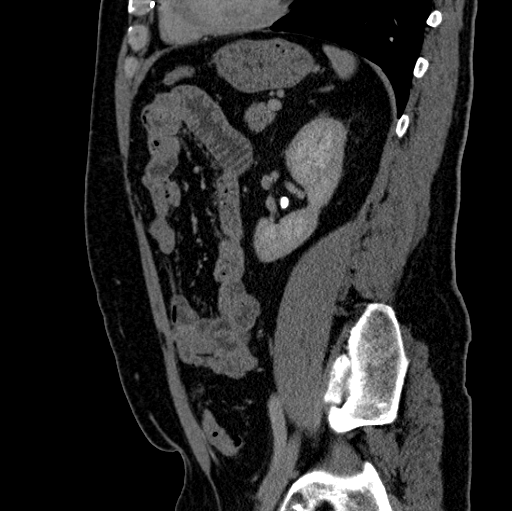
Sagittal reformat of a delayed-phase CT, soft-tissue window.
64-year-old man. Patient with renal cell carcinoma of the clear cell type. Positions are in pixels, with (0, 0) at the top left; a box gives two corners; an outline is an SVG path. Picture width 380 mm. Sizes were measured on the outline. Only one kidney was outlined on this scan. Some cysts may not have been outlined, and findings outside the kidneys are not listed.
- Left kidney (part 1 of 2): box x1=281 y1=199 x2=289 y2=207
- Left kidney (part 2 of 2): outline M327 113L329 117L343 122L348 130L343 169L338 186L327 205L321 208L315 229L303 244L283 257L267 262L261 261L253 244L257 221L261 218L269 217L271 210L275 208L281 218L307 205L305 197H297L287 188L289 182L297 188L300 186L286 167L284 152L302 125L315 116Z